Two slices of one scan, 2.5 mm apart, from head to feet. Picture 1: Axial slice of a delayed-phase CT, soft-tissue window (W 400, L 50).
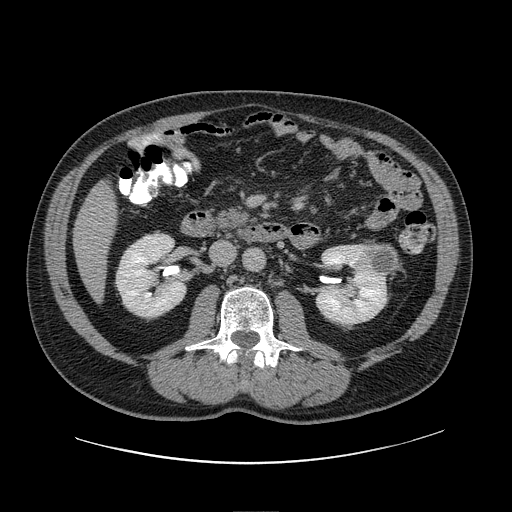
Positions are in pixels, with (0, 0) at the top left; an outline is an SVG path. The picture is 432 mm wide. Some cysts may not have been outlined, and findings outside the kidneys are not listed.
| Finding | Details | Position |
|---|---|---|
| Right kidney | 75 × 61 mm, mean 150 HU | outline M159 232L171 236L175 247L179 249L181 257L175 263L185 273L186 291L179 304L163 315L149 319L135 315L124 307L116 287V270L124 251L142 236Z |
| Left kidney | 73 × 63 mm | outline M340 244H366L353 266L357 271H369L377 276H386L387 303L368 321L348 326L332 323L316 307L315 288L322 284L318 277L321 275L339 276L344 284L346 277L352 274L346 265L337 271L324 272L319 266L322 262L321 254L327 248Z |
| Tumor in the middle part of the left kidney | 40 × 27 mm, averaging 65 HU | outline M372 243L388 244L392 246L397 253L401 265L392 273L387 275H378L370 270H357L354 264L365 245Z |
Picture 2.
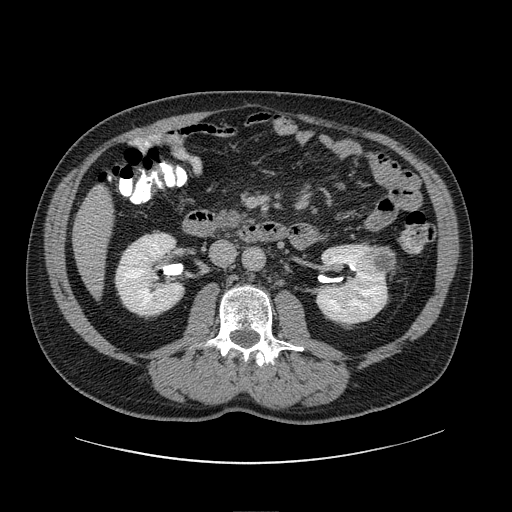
| Finding | Details | Position |
|---|---|---|
| Right kidney | 74 mm in long axis | outline M155 231L164 232L174 236L181 252V256L173 259L181 262L183 267V278L181 281L184 292L175 305L162 313L150 316L138 315L124 307L117 293L116 268L128 244L145 234Z |
| Left kidney | 73 mm in long axis, mean 160 HU | outline M340 244L373 245L365 253L363 259L375 272L386 273V304L366 321L342 324L324 316L316 303V288L320 284L316 277L317 268L322 263V253Z |
| Outer part of the tumor in the middle part of the left kidney | 29 mm in long axis | outline M374 246H387L395 253V267L387 272H376L364 259V255Z |
Pathology of the tumor in the middle part of the left kidney: clear cell RCC.